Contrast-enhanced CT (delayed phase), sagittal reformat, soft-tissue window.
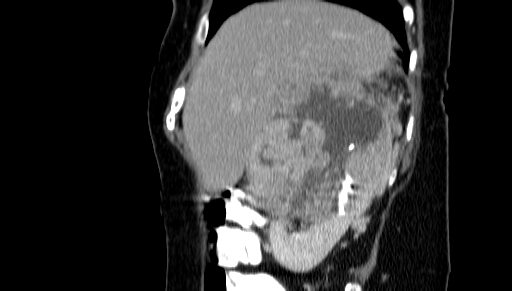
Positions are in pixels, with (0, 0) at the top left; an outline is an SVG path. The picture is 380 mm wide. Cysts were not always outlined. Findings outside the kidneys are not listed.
[{"finding": "mass in the right kidney", "details": "12.2 × 9.9 cm", "outline": "M320 73L344 75L358 79L367 92L395 120L392 146L396 156L391 169L374 191L358 187L354 183L343 186L330 213L316 217L277 219L257 207L254 196L247 189L246 170L251 146L275 112L277 91L292 81Z"}, {"finding": "right kidney", "outline": "M348 184H355L368 192L375 190L372 201L364 213L351 223L337 244L313 268L305 272H293L273 259L269 241V227L273 218H316L330 214L343 186Z"}]
The mass in the right kidney proved to be renal cell carcinoma of the clear cell type.